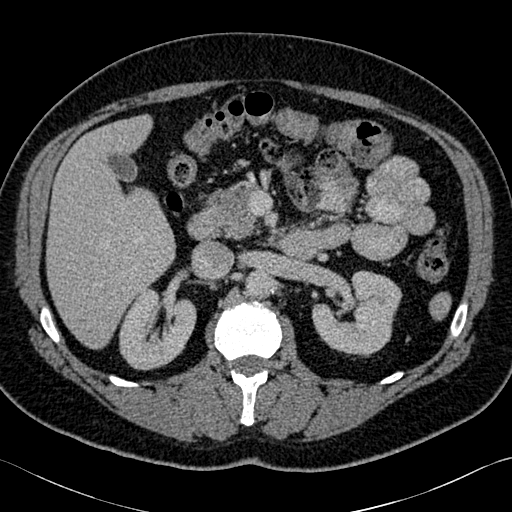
Picture 1: Axial slice of a contrast-enhanced CT, soft-tissue window (W 350, L 50).
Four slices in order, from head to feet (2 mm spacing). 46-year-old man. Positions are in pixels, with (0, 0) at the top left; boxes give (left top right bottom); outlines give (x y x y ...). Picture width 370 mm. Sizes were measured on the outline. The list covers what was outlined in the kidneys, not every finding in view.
The right kidney is seen (64 mm in long axis); outline (150 288 161 298 163 293 168 292 173 293 176 301 185 299 191 301 195 309 195 323 180 354 162 365 146 369 134 367 122 357 119 348 120 328 143 291). The left kidney (part 1 of 2) is seen; outline (346 291 348 292 350 299 348 305 346 305 347 300 344 292). The picture shows the left kidney (part 2 of 2), outline (360 271 372 272 388 278 400 287 401 292 389 339 380 350 365 356 339 351 329 347 315 329 312 319 313 306 324 304 335 312 340 310 339 321 354 321 354 308 358 303 354 296 352 277).
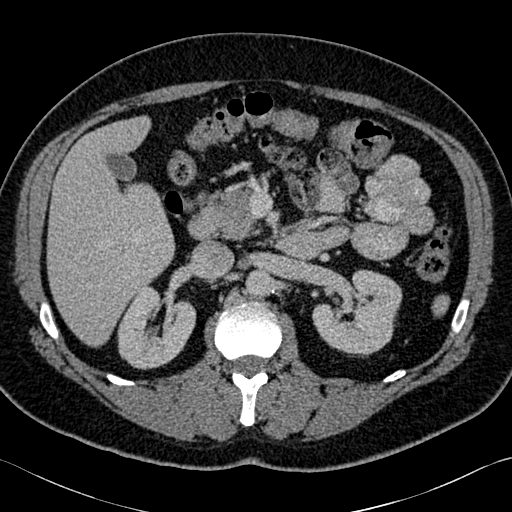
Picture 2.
Right kidney: 64 × 54 mm; outline (152 287 161 299 168 292 173 295 175 302 188 301 195 310 194 326 182 351 174 358 158 366 141 368 133 366 120 356 118 347 119 326 142 288). Left kidney: 69 × 57 mm; outline (361 270 372 271 388 277 400 287 402 295 389 341 378 351 365 355 349 353 331 347 320 336 312 319 312 311 319 304 327 304 333 309 344 306 346 299 341 292 347 287 350 291 349 305 340 319 349 322 353 320 353 309 359 302 354 295 352 277 354 273).
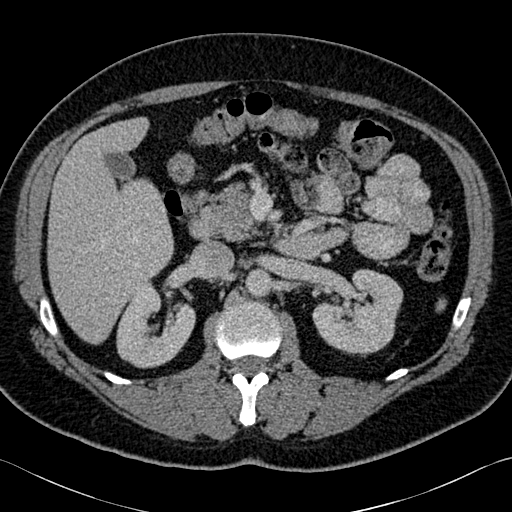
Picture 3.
The right kidney (part 1 of 2) is seen (64 mm in long axis); outline (150 283 159 294 161 304 146 321 149 334 161 334 169 308 177 303 190 304 194 310 195 320 184 346 173 358 158 365 141 367 120 357 116 336 119 322 142 285). Right kidney (part 2 of 2): 7 mm in long axis; box (164 290 171 298). The picture shows the left kidney (part 1 of 2), outline (346 285 351 286 352 291 355 294 348 302 341 292 342 288). The left kidney (part 2 of 2) is seen (69 × 59 mm); outline (364 269 391 278 400 286 403 295 396 312 392 336 387 344 374 352 350 353 327 344 314 324 312 312 314 307 323 303 352 309 356 305 372 301 369 295 363 297 357 295 353 284 354 273).
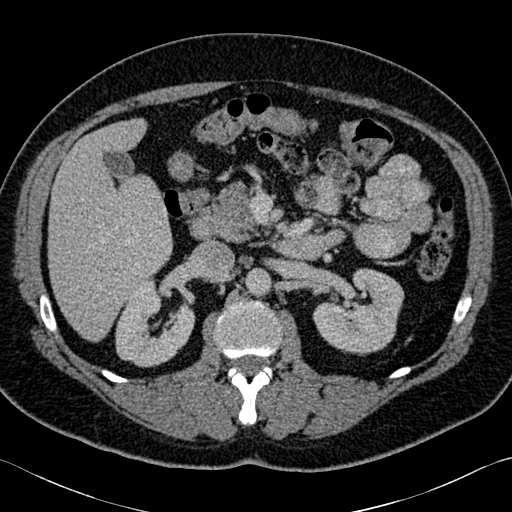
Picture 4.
The right kidney is seen (64 × 54 mm); outline (152 279 157 288 162 283 165 283 171 294 169 297 162 297 159 310 148 319 150 335 159 335 170 319 169 313 183 303 187 303 191 308 194 322 186 343 174 356 158 364 142 366 120 358 116 351 115 333 130 295 142 281). Left kidney (part 1 of 2): 12 mm in long axis; outline (346 286 350 286 354 293 354 296 349 301 346 300 342 292 342 290). The picture shows the left kidney (part 2 of 2), 69 × 60 mm; outline (360 269 374 270 387 275 401 285 404 295 393 337 381 349 365 353 344 351 329 344 313 319 315 308 325 302 333 302 350 309 356 305 371 302 369 295 358 290 353 282 355 271).